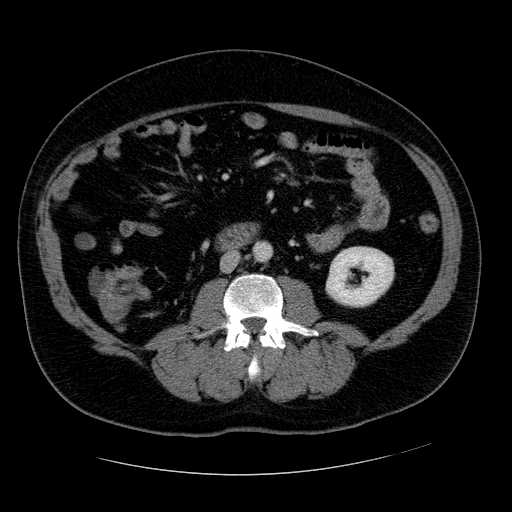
Picture 1: Contrast-enhanced CT, axial slice, soft-tissue window.
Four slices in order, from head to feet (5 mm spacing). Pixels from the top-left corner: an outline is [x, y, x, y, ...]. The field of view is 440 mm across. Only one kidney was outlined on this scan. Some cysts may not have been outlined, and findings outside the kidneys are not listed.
FINDINGS: The picture shows the left kidney, 6.5 × 5.4 cm; outline [351, 246, 368, 246, 383, 251, 393, 258, 392, 284, 371, 305, 340, 305, 327, 295, 325, 287, 329, 266, 341, 250].
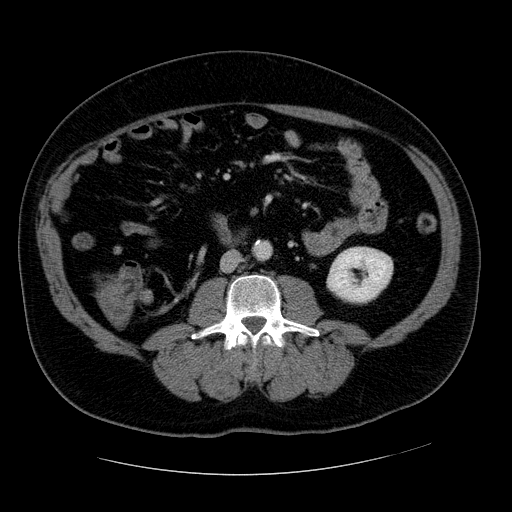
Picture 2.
FINDINGS: The left kidney is seen (6.3 × 5.0 cm); outline [355, 246, 367, 246, 383, 251, 393, 259, 394, 267, 387, 286, 376, 298, 364, 304, 344, 302, 334, 297, 326, 286, 326, 278, 334, 258, 340, 251].
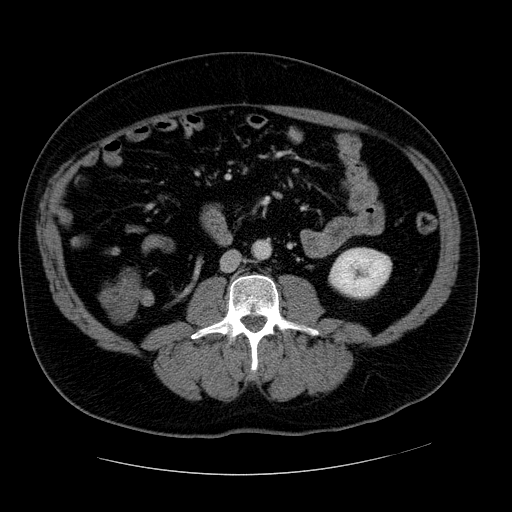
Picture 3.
FINDINGS: Left kidney: 5.8 cm in long axis; outline [354, 247, 380, 251, 390, 257, 392, 263, 386, 283, 377, 294, 364, 299, 344, 296, 333, 290, 328, 281, 335, 259, 343, 251].
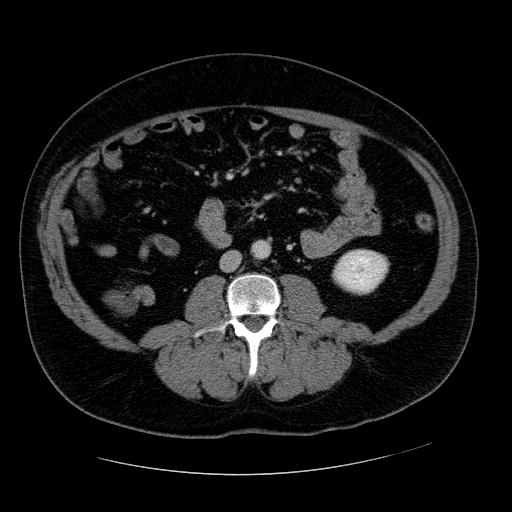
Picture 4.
FINDINGS: Left kidney: 5.2 × 4.1 cm; outline [366, 249, 379, 252, 387, 257, 389, 263, 387, 274, 374, 291, 360, 295, 344, 291, 333, 283, 332, 273, 334, 264, 347, 251].